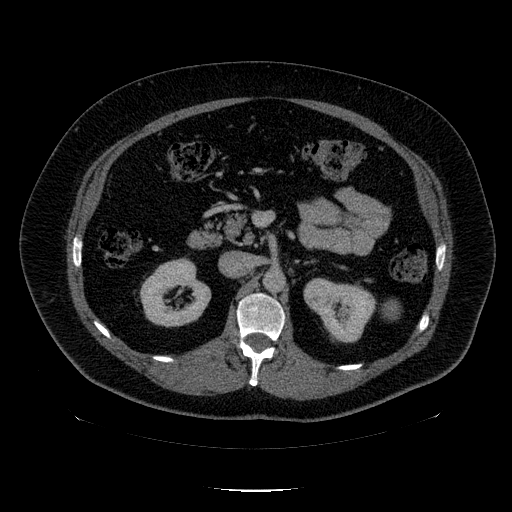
Picture 1: Axial slice of a contrast-enhanced CT, soft-tissue window (W 450, L 110).
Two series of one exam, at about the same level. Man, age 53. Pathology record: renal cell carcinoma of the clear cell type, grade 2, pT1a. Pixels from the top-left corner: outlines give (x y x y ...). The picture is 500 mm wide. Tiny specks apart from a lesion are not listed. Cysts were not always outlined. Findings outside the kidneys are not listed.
[{"finding": "right kidney", "details": "72 mm in long axis, averaging 135 HU", "outline": "(180 258 190 260 196 268 197 279 210 289 209 302 201 316 192 322 168 327 154 324 145 317 140 298 141 285 161 264)"}, {"finding": "left renal mass", "details": "30 mm in long axis, about 130 HU", "outline": "(315 278 325 280 329 286 330 293 328 302 322 306 312 307 308 306 303 295 303 290 307 283)"}, {"finding": "left kidney", "details": "averaging 130 HU", "outline": "(320 278 337 284 359 285 374 297 375 310 355 342 340 342 333 339 324 329 319 315 310 309 323 306 330 300 329 286)"}]
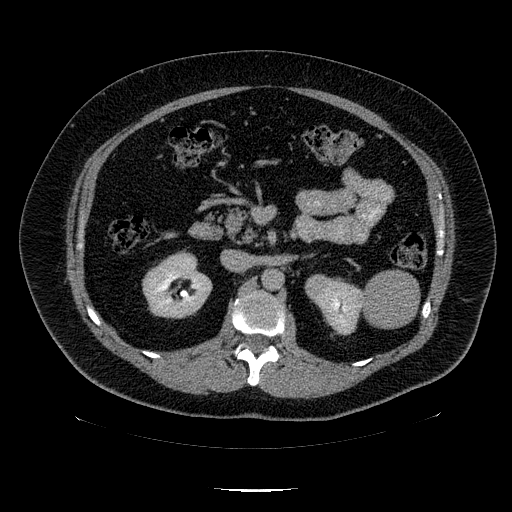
Picture 2: Contrast-enhanced CT, axial slice, soft-tissue window (W 360, L 60).
[{"finding": "right kidney", "details": "72 mm in long axis, about 115 HU", "outline": "(182 250 196 257 197 270 209 277 212 284 209 295 192 315 181 318 155 316 148 309 142 290 145 274 171 254)"}, {"finding": "left renal mass", "details": "29 mm in long axis, mean 90 HU", "outline": "(313 274 323 274 329 277 331 280 327 296 316 300 310 299 307 296 304 288 307 278)"}, {"finding": "left kidney", "details": "59 × 48 mm, averaging 115 HU", "outline": "(330 278 340 278 362 289 364 300 355 330 347 335 338 334 327 325 318 307 312 301 327 296 332 284)"}]
Mean attenuation of the left renal mass: 130 HU on picture 1 and 90 HU on picture 2.